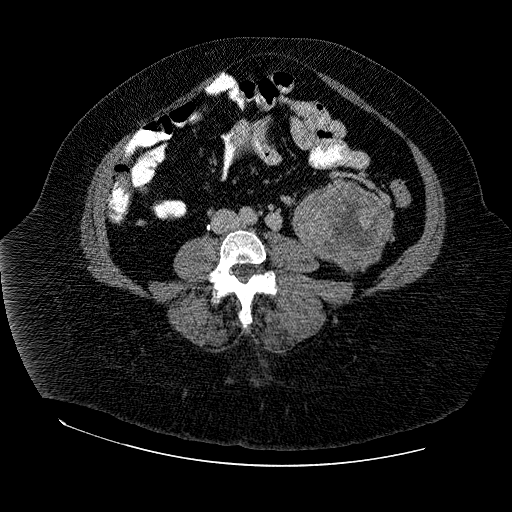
Contrast-enhanced CT (delayed phase), axial slice, soft-tissue window.
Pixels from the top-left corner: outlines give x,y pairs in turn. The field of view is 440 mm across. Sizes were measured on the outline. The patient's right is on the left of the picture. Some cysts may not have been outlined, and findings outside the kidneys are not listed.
Mass in the left kidney: 88 × 72 mm; outline (338,179,356,182,361,188,377,196,392,210,392,236,385,244,378,262,368,265,364,270,347,272,336,264,316,257,299,241,292,225,293,212,304,196,313,190).
The mass in the left kidney proved to be renal cell carcinoma of the clear cell type.